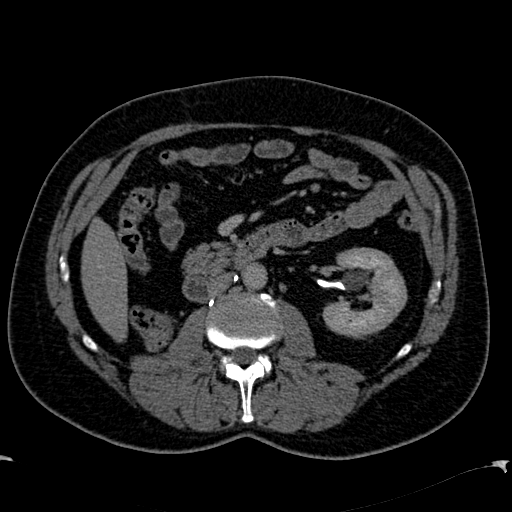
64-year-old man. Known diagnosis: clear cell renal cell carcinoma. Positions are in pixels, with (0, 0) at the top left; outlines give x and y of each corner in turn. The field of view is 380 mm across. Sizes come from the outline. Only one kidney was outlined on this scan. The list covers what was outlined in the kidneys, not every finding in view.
FINDINGS: The picture shows the left kidney, 70 × 63 mm, about 105 HU; <outline>352 248 371 248 383 252 393 261 402 276 407 297 403 308 386 327 363 338 355 338 329 329 323 319 322 309 325 303 337 301 341 295 352 300 353 308 370 307 371 303 357 297 368 292 364 284 359 289 348 291 324 286 325 281 342 279 346 273 339 270 327 276 335 264 336 255</outline>.
Axial slice of a delayed-phase CT, soft-tissue window (W 450, L 110), mean of 3 thin slices.